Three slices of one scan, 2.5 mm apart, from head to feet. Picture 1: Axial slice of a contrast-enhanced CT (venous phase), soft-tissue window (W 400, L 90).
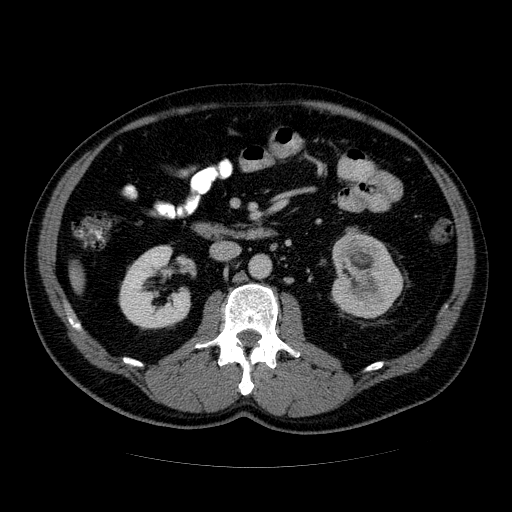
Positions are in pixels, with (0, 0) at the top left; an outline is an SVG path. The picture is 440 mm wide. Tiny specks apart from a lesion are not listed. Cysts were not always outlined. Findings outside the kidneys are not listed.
FINDINGS:
1. The picture shows the right kidney, 76 × 63 mm; outline M168 245L172 250L168 264L174 271L165 278L160 273L150 278L147 289L158 290L159 295L152 302L158 305L164 304L171 292L182 286L186 287L190 296L189 310L186 318L174 325L143 329L127 320L121 310L120 285L128 268L141 254L156 246Z.
2. The edge of the left renal mass is seen (70 mm in long axis); outline M347 227H356L360 233L355 243L373 258V273L379 279L378 288L380 298L376 303L366 304L352 292L357 278L362 271L351 265L347 256L351 243L345 236Z.
3. Left kidney: outline M360 234L371 236L385 244L401 272L403 283L400 294L387 311L374 318L359 317L341 311L333 302L331 293L336 272L332 251L333 245L340 237L344 236L350 241L346 256L351 265L362 271L352 292L363 303L376 304L381 298L378 288L380 279L374 273L373 258L360 250L355 243Z.
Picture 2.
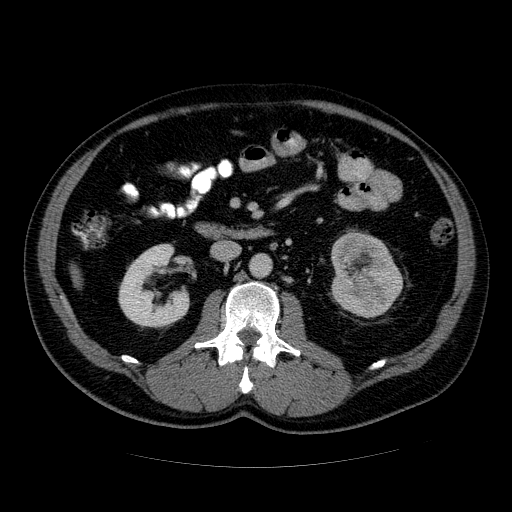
FINDINGS:
1. Right kidney: 76 mm in long axis; outline M157 244H171L174 249L173 259L167 267L171 270L155 273L143 287L160 292L158 301L163 303L169 292L183 287L188 292V310L170 325L152 327L135 324L120 308V283L127 266L141 253Z.
2. The picture shows the left kidney (part 1 of 2), outline M343 235L344 240L339 250L342 258L341 262L336 266L333 277L331 252L334 241Z.
3. The left kidney (part 2 of 2) is seen; outline M367 234L385 244L402 278L398 298L387 311L372 318L358 316L343 309L333 300L331 291L332 281L335 291L352 297L367 312L377 310L386 303L390 265L379 252L371 250Z.
4. The picture shows a left renal mass, 74 × 51 mm; outline M348 229L367 234L371 250L379 252L389 265L385 287L387 300L383 305L371 311L362 308L352 297L333 288L336 266L341 263L343 257L340 250L345 240L344 235Z.
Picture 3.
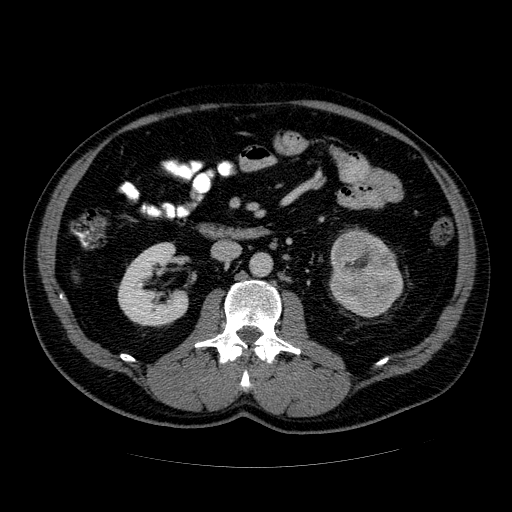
FINDINGS:
1. The picture shows the right kidney, outline M171 243L174 246L175 261L158 267L143 288L161 292L162 301L169 292H186L187 310L167 325L137 324L120 308V282L129 264L141 252L155 244Z.
2. The picture shows the left kidney (part 1 of 3), outline M337 238V245L332 267L330 255L333 243Z.
3. The picture shows the left kidney (part 2 of 3), outline M397 266L401 273L400 297L387 311L371 318L346 310L335 300L331 291L340 298L353 302L362 312L374 315L382 311L394 295L399 282Z.
4. The left kidney (part 3 of 3) is seen; outline M372 235L380 238L387 247L376 246L372 241Z.
5. Left renal mass: 77 mm in long axis; outline M348 229L366 230L376 246L388 248L396 257L398 282L394 295L382 311L374 314L361 312L353 302L340 298L330 289L329 281L338 237Z.
IMPRESSION: Pathology of the left renal mass: renal cell carcinoma of the clear cell type.